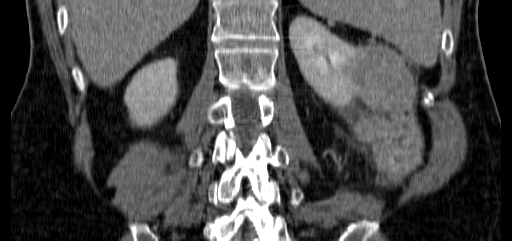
Coronal reformat of a delayed-phase CT, soft-tissue window (W 450, L 110).
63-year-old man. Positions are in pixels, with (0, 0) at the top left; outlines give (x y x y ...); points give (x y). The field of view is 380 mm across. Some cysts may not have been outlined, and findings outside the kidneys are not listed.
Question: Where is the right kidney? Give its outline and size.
Answer: Outline (171 57 177 64 177 93 174 102 151 125 144 127 136 125 131 121 124 99 133 75 148 63), 57 × 37 mm.
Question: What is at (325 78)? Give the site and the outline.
Answer: Left kidney, 78 × 43 mm; outline (303 14 313 18 353 45 352 54 340 66 342 76 353 90 354 97 350 106 340 108 326 102 305 80 288 36 289 26 297 16).
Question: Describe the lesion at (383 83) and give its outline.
Answer: Tumor in the left kidney, 110 × 48 mm; outline (369 38 388 45 403 56 417 88 415 102 407 113 416 120 422 138 421 162 396 183 388 183 373 163 367 146 354 137 352 126 367 107 355 96 351 85 341 71 341 65 352 55 355 47 367 44).
Pathology of the tumor in the left kidney: clear cell RCC.